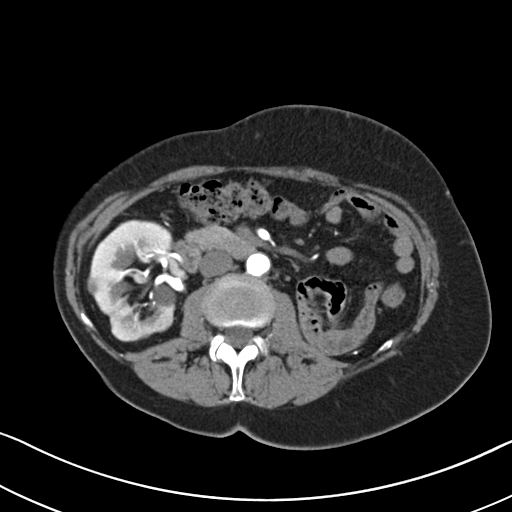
Contrast-enhanced CT (arterial phase), axial slice, soft-tissue window.
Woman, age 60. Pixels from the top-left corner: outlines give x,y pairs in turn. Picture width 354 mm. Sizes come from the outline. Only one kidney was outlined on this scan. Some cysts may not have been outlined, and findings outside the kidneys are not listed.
The right kidney is seen (86 × 60 mm); outline (133,219,153,221,161,224,171,236,167,271,168,283,173,290,167,286,159,288,155,300,160,306,175,304,173,322,163,331,135,341,121,341,112,333,109,318,96,304,92,295,98,289,97,284,88,280,92,256,96,246,120,222). The edge of the right renal mass is seen (15 × 14 mm); outline (167,287,173,291,175,296,174,304,160,305,156,302,156,293,159,288).